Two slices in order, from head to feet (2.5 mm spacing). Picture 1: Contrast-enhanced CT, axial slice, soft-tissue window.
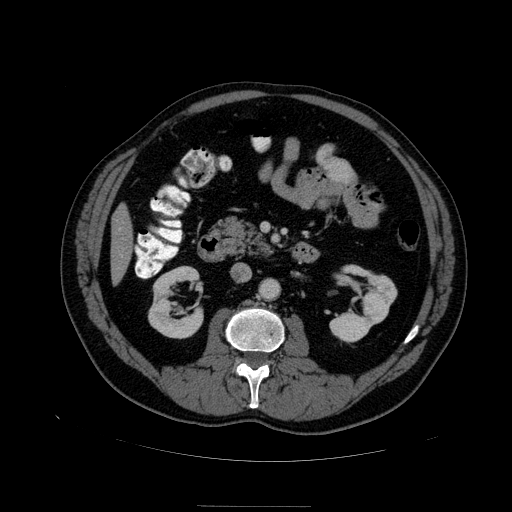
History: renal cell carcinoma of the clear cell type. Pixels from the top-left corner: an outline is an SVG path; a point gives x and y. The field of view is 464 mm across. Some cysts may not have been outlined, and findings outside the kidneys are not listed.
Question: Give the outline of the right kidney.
Answer: Outline M176 267H193L199 275L198 290H195L189 280L180 281L173 287L174 294L168 299L184 308L194 304L199 296L203 321L189 337L170 338L152 328L147 315L153 299L152 286L159 276Z, 68 × 50 mm.
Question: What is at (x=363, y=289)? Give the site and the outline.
Answer: Left kidney; outline M349 264L389 277L397 292L386 318L372 326L363 338L351 343L340 341L331 333L329 321L333 318L334 313L346 311L351 297L357 295L350 286L342 285L341 283L342 267Z.
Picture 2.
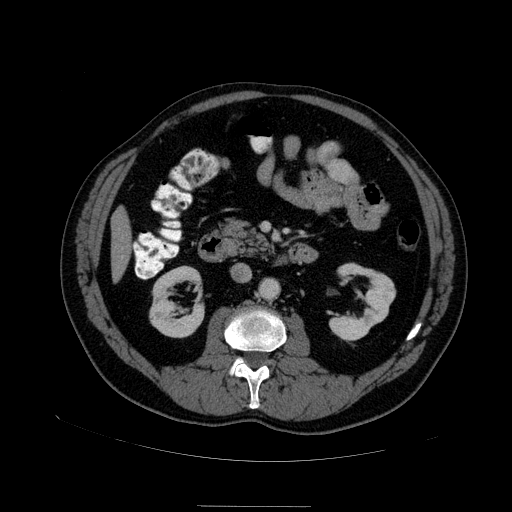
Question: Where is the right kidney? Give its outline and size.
Answer: Outline M186 266L199 272L204 317L193 333L176 338L160 333L150 322L152 289L156 279L166 272Z, 67 × 51 mm.
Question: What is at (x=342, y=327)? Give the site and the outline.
Answer: Left kidney; outline M348 262L382 272L391 278L396 291L386 318L372 327L364 336L351 341L339 338L329 327L331 311L342 315L347 311L360 315L365 305L361 299H355L354 289L365 293L369 284L367 277L355 276L345 285L339 283L337 269Z.